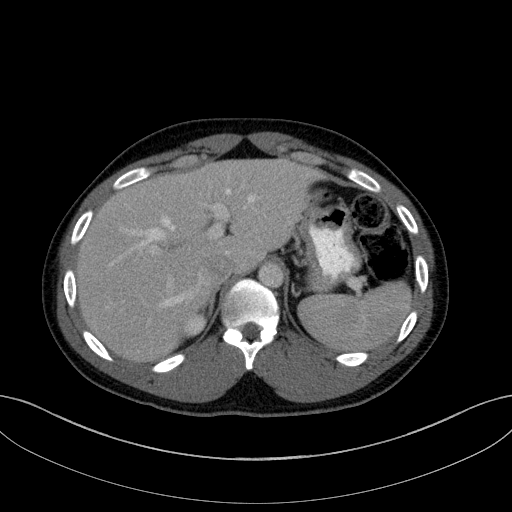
Picture 1: Venous-phase CT, axial slice, soft-tissue window (W 450, L 110), mean of 3 thin slices.
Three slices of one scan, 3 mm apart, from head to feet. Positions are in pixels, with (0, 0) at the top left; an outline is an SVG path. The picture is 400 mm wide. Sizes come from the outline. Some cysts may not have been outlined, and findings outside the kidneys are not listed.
The right kidney is seen (1.9 × 1.4 cm, averaging 165 HU); outline M196 315H203L205 322L204 327L201 331L194 335H188L184 328L188 319Z.
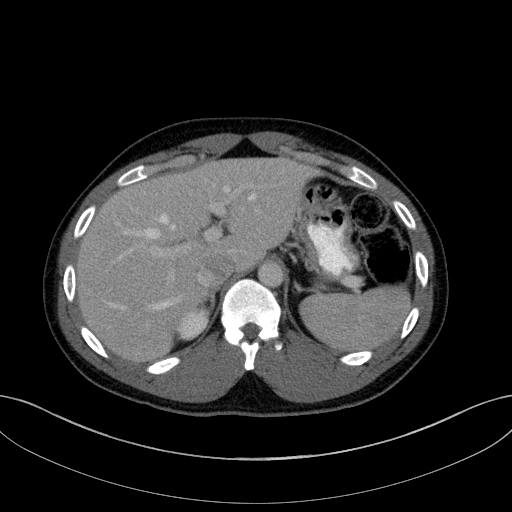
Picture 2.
Right kidney: 3.0 × 1.9 cm, about 175 HU; outline M199 309H206L208 313V318L204 330L199 335L191 339L186 340L182 339L177 329L182 317L190 311Z.
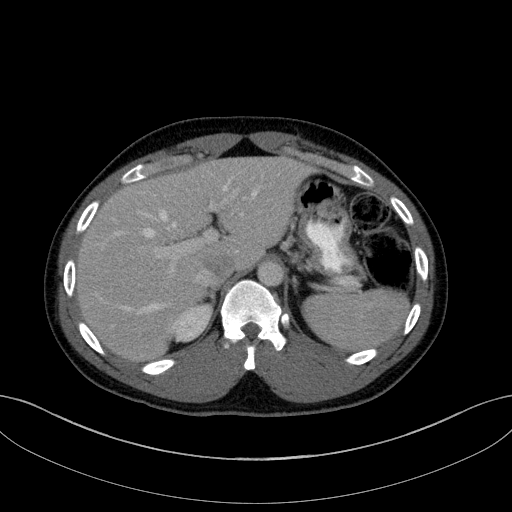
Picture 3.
The right kidney is seen (3.9 cm in long axis, mean 180 HU); outline M210 304L212 311L204 331L190 341H175L168 330L169 323L181 312L192 306Z.